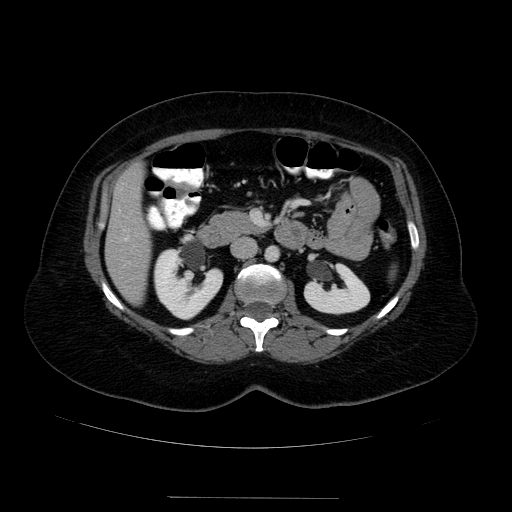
Contrast-enhanced CT, axial slice, soft-tissue window.
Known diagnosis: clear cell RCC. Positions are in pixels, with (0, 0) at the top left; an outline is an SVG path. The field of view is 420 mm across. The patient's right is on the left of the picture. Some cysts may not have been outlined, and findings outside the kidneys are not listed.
[{"finding": "right kidney", "details": "60 × 57 mm", "outline": "M168 249L179 251L184 263L179 268V273L188 270L192 271L194 275L191 282L194 284L201 282L204 272L211 268H218L223 274L218 292L204 308L189 319H182L172 314L159 301L155 293V262L159 253Z"}, {"finding": "left kidney", "details": "55 mm in long axis", "outline": "M337 263H341L368 288V304L352 312L331 314L321 312L305 300V284L315 274L327 271L331 279L324 281L325 288H329L333 283L341 287L343 282L335 267Z"}]